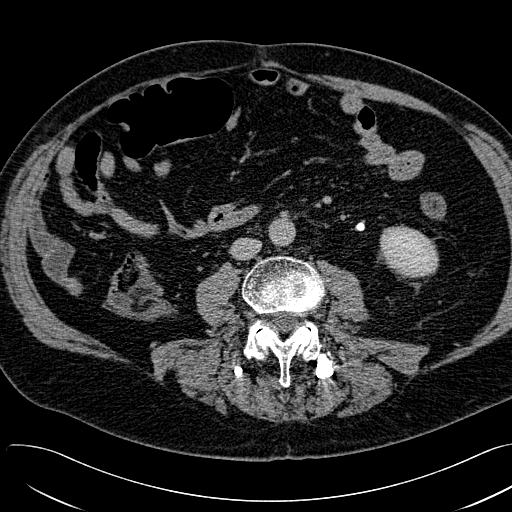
Picture 1: Delayed-phase CT, axial slice, soft-tissue window (W 350, L 50).
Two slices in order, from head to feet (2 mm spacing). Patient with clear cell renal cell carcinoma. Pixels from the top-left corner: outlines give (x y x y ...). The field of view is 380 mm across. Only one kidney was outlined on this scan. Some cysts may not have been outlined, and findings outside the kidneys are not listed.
The left kidney is seen (51 × 37 mm, averaging 110 HU); outline (403 225 416 229 432 239 439 258 436 273 417 278 403 278 387 268 380 254 379 240 383 229).
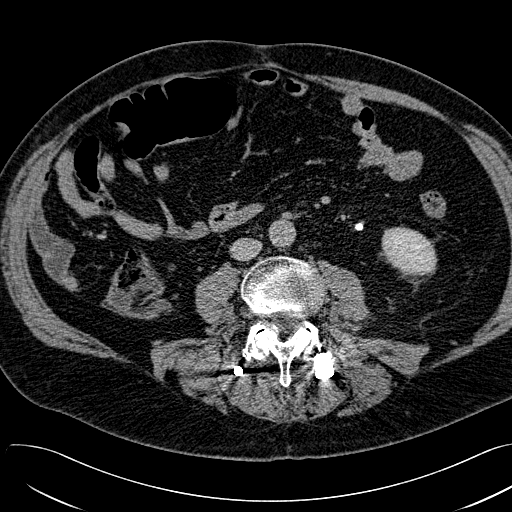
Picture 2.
The picture shows the left kidney, 49 × 34 mm, about 110 HU; outline (401 226 416 230 430 239 437 259 435 272 420 276 402 275 386 262 382 254 384 229).